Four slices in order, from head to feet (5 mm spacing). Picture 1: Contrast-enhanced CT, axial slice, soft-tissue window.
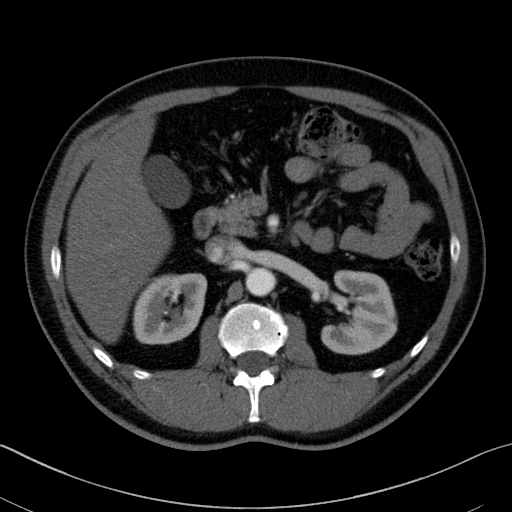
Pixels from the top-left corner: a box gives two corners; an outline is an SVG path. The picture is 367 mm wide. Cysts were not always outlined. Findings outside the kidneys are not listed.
| Finding | Details | Position |
|---|---|---|
| Right kidney | 66 × 47 mm | outline M170 273L203 274L207 283L204 305L194 331L182 339L169 343L150 344L140 342L135 338L133 328L135 302L154 277Z |
| Left kidney | 64 × 56 mm | outline M339 270L376 274L388 287L397 317L391 320L397 322V329L385 344L373 351L355 355L336 353L321 340L324 325L347 321L345 315L327 299L330 290L346 295L334 283V275Z |
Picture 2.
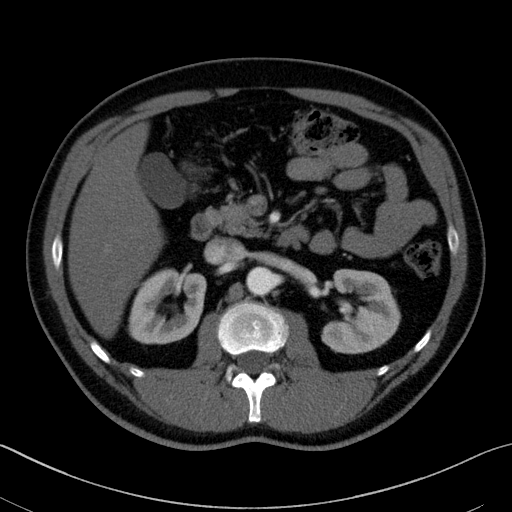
| Finding | Details | Position |
|---|---|---|
| Right kidney | 69 mm in long axis | outline M166 268L204 275L206 289L203 309L193 331L179 340L161 344L143 343L131 337L128 331L129 316L134 297L145 278Z |
| Left kidney | 64 × 57 mm | outline M339 269L368 271L381 275L386 280L397 303L400 319L397 331L385 343L370 351L355 354L336 352L321 339L326 322L342 317L338 310L337 298L351 301L355 307L365 305L355 293H340L330 288L334 273Z |
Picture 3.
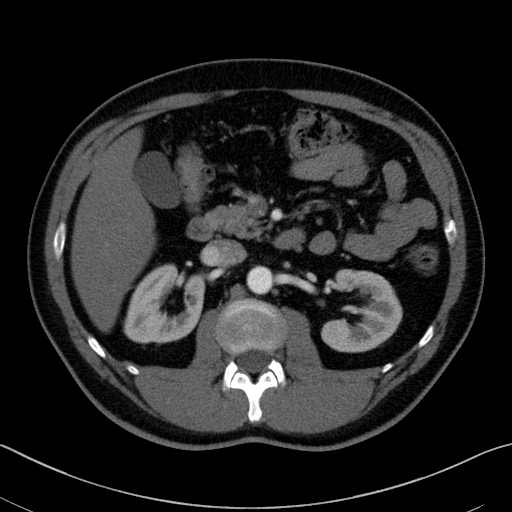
| Finding | Details | Position |
|---|---|---|
| Right kidney | 70 × 53 mm | outline M172 264L179 271L183 270L187 276L196 273L203 276L205 288L202 309L196 325L189 334L173 341L141 343L133 341L123 334L122 324L131 296L138 282L146 274L160 265Z |
| Left kidney | 64 mm in long axis | outline M341 269L363 270L382 275L388 280L402 308V317L396 330L383 342L366 351H337L325 344L321 337L322 326L326 321L344 318L352 324L361 319L358 315L341 309L345 304L358 307L364 303V299L357 294V290L342 292L332 289L335 275Z |
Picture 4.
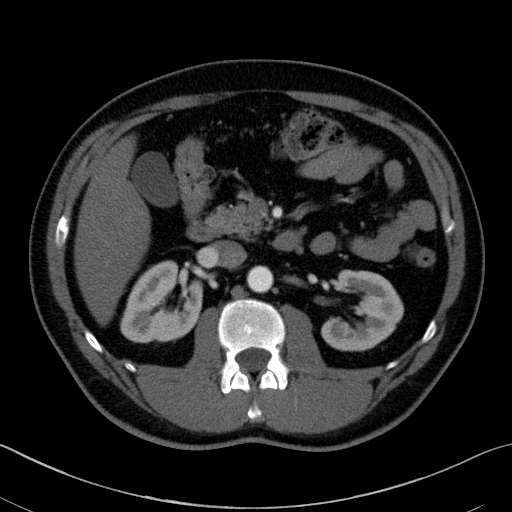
| Finding | Details | Position |
|---|---|---|
| Right kidney | 69 mm in long axis | outline M163 261H172L179 268L187 270L188 280L196 278L201 280L203 290L201 310L193 328L185 335L164 342H136L121 334L120 320L135 281L145 270Z |
| Left kidney (part 1 of 2) | – | box x1=329 y1=298 x2=338 y2=303 |
| Left kidney (part 2 of 2) | 63 × 57 mm | outline M346 269L381 275L389 281L403 306V314L396 328L377 345L362 351H341L327 343L321 334L323 323L330 317L339 316L353 325L354 321L363 320L350 308L359 302V295L334 288L338 273Z |